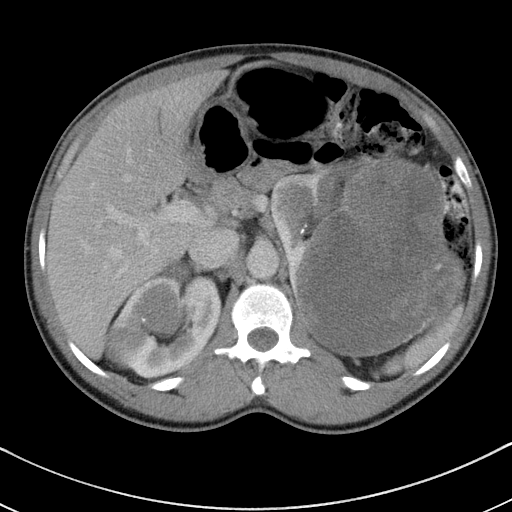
Picture 1: Venous-phase CT, axial slice, soft-tissue window (W 350, L 50).
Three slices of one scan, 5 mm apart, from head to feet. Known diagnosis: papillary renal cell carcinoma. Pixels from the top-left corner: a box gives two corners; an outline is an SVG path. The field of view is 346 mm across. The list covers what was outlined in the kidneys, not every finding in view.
[{"finding": "right kidney (part 1 of 2)", "outline": "M160 276L163 281L148 288L140 298L138 317H131L119 323H113L136 288Z"}, {"finding": "right kidney (part 2 of 2)", "outline": "M194 276L209 277L218 290L221 306L214 331L201 352L180 369L156 377H143L129 369L148 332L172 334L181 324L184 311L178 291L179 286Z"}, {"finding": "left kidney (part 1 of 2)", "outline": "M272 207L274 214L288 226L297 227L307 220L314 221L291 281L283 245L275 228Z"}, {"finding": "left kidney (part 2 of 2)", "outline": "M320 173L322 192L314 190L304 182L291 180L275 189L272 201L275 184L286 176Z"}, {"finding": "tumor in the left kidney", "details": "145 × 142 mm, mean 35 HU", "outline": "M392 155L422 166H430L444 188L446 211L442 220V231L446 246L462 262L465 279L461 296L441 321L391 350L375 355L352 356L337 354L317 343L307 330L297 311L291 282L315 221L308 219L297 226H292L274 214L272 206L275 190L279 186L293 181L309 185L314 190L321 193L320 172L337 166L351 165L366 158L378 159Z"}]
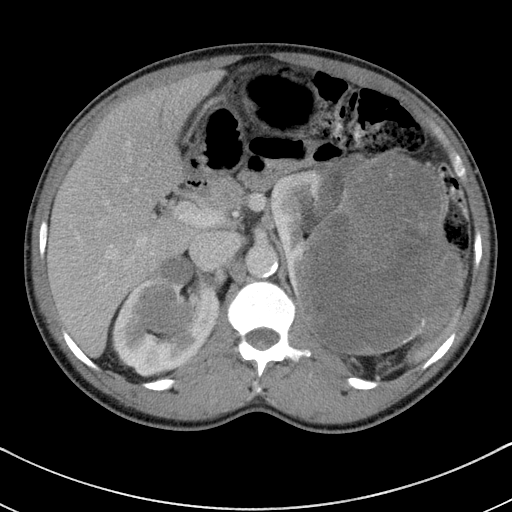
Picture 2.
[{"finding": "right kidney", "details": "mean 115 HU", "outline": "M151 279L138 299L137 313L143 326L154 333L172 335L183 329L192 320V306L183 296L187 295L189 288L199 283L211 286L219 301L218 315L210 335L190 360L172 370L144 376L119 359L113 346V327L123 303L135 286Z"}, {"finding": "tumor in the left kidney (part 1 of 3)", "details": "9 × 7 mm", "box": "x1=285 y1=199 x2=296 y2=211"}, {"finding": "tumor in the left kidney (part 2 of 3)", "details": "17 × 11 mm", "outline": "M304 192L310 194L313 199L314 208H306L303 206L301 208L296 202L294 193Z"}, {"finding": "tumor in the left kidney (part 3 of 3)", "details": "143 × 112 mm, averaging 35 HU", "outline": "M397 150L434 166L444 183L448 202L443 222L445 239L460 254L466 271L462 300L441 330L430 336L418 338L376 355L338 353L323 345L311 332L298 309L292 285L296 264L318 219L316 203L321 180L314 170L323 163L371 158L376 154Z"}, {"finding": "left kidney", "outline": "M313 170L320 180L315 203L317 219L296 264L292 284L275 228L271 195L274 184L284 176Z"}]
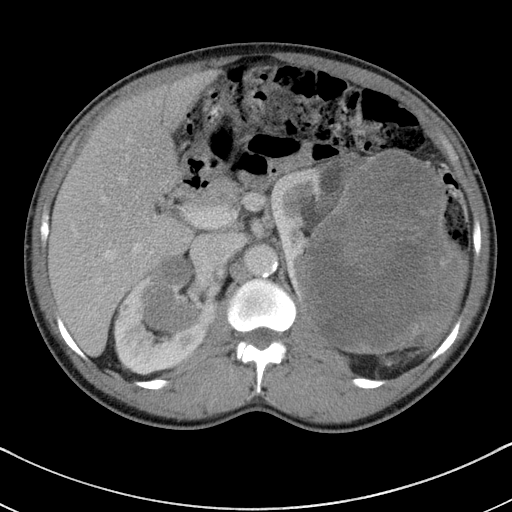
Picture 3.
[{"finding": "right kidney", "details": "averaging 115 HU", "outline": "M148 276L149 281L140 297L144 323L155 335L161 332L174 334L192 324L195 307L185 295L198 297L202 301L206 297H212L214 303L213 320L201 344L181 362L168 369L147 374L133 372L121 363L115 351V316L126 295Z"}, {"finding": "left kidney", "outline": "M314 168L319 173L320 204L324 213L313 227L297 260L295 290L287 273L272 215L271 192L274 184L282 176Z"}, {"finding": "tumor in the left kidney", "details": "143 × 122 mm, about 35 HU", "outline": "M385 150H402L431 163L441 175L446 196L443 215L446 232L460 246L467 261L464 289L450 321L430 344L377 355L347 352L331 345L314 330L295 292L298 260L313 227L325 213L320 204V173L316 166L346 155L363 158Z"}]